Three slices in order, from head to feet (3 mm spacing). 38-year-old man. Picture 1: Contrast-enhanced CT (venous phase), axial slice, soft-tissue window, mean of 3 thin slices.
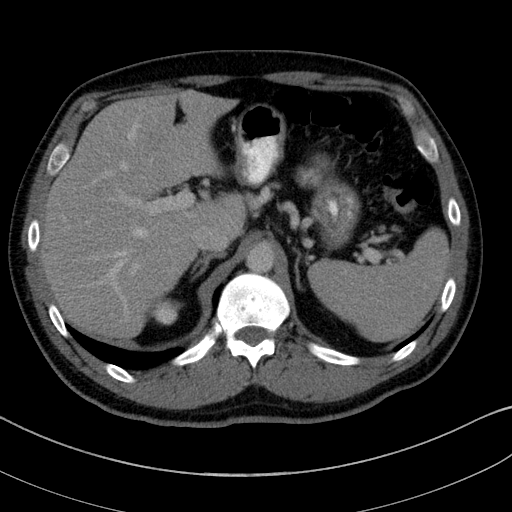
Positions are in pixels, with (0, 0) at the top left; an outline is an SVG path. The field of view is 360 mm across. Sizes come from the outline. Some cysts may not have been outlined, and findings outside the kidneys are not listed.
- Right kidney: 20 mm in long axis; outline M167 300L174 304H178V307L177 316L175 321L169 324H166L157 321L152 315V313L157 304Z
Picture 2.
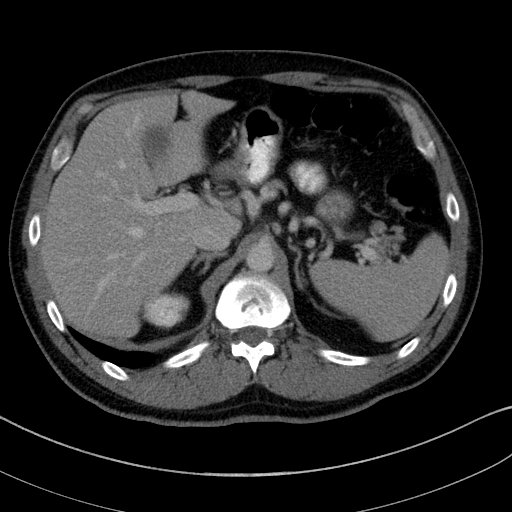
- Right kidney: 33 × 24 mm; outline M164 294L181 295L188 300V307L178 322L167 327L157 325L146 319L145 307L150 300Z
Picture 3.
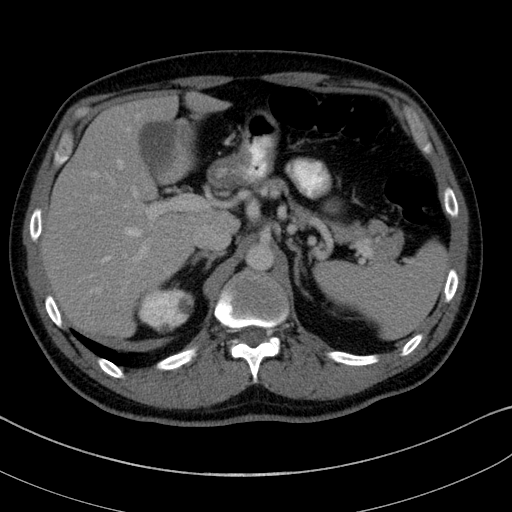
- Right kidney: 40 mm in long axis; outline M174 288L189 293L193 301L192 304L184 297L179 299L177 303L179 311L189 315L186 321L172 330L169 324L165 322L161 325L160 332L143 322L139 317L142 300L145 294L152 291Z